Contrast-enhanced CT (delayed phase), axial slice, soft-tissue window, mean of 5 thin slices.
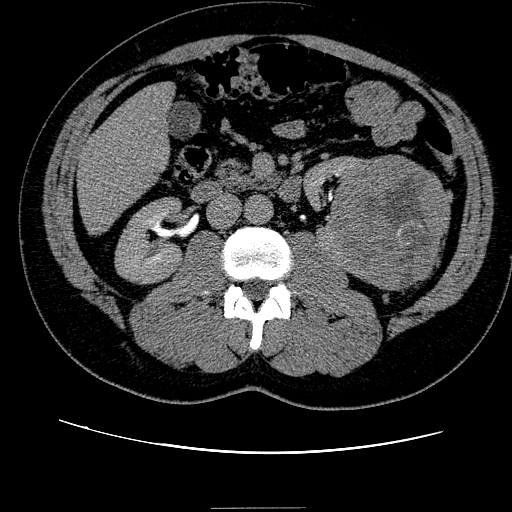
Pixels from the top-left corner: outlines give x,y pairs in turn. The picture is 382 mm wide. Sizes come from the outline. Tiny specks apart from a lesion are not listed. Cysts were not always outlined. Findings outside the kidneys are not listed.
- Right kidney: 7.2 × 5.0 cm; outline (164,197,179,199,185,216,180,231,182,236,169,239,170,241,179,244,182,251,182,260,177,268,162,280,144,284,120,276,115,267,115,252,120,236,132,215,155,200)
- Left kidney (part 1 of 2): outline (318,225,321,225,324,226,320,237,320,246,316,233)
- Left kidney (part 2 of 2): outline (351,156,359,158,341,173,338,179,334,177,332,181,325,182,325,192,331,189,333,190,331,201,321,210,314,210,304,189,306,172,317,164,332,158)
- Left renal mass: 10.6 cm in long axis; outline (389,154,403,156,433,172,443,189,451,194,448,228,436,264,428,277,400,291,380,289,346,271,320,247,326,216,338,180,345,169,359,159)
Tissue diagnosis of the left renal mass: clear cell RCC.